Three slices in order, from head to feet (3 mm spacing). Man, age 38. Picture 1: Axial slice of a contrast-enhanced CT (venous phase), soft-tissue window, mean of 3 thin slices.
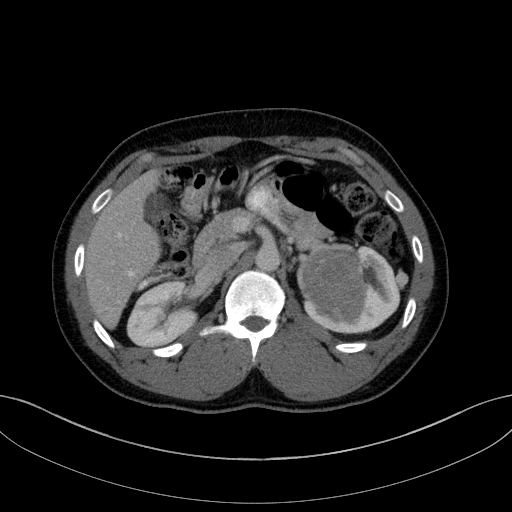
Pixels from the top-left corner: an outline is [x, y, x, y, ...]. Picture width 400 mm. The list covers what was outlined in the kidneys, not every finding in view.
Right kidney: 61 mm in long axis; outline [178, 281, 183, 283, 185, 294, 180, 304, 196, 313, 196, 321, 166, 344, 146, 347, 134, 344, 128, 335, 127, 325, 135, 302, 141, 294, 161, 283]. The picture shows a tumor in the left kidney, 62 mm in long axis; outline [324, 246, 347, 248, 356, 252, 360, 262, 365, 297, 357, 315, 346, 318, 325, 313, 303, 297, 298, 273, 301, 262, 310, 252]. Left kidney: outline [348, 247, 372, 248, 386, 258, 393, 269, 399, 292, 396, 310, 371, 330, 360, 333, 333, 331, 314, 322, 304, 309, 304, 298, 325, 313, 346, 319, 359, 314, 366, 289, 359, 255].
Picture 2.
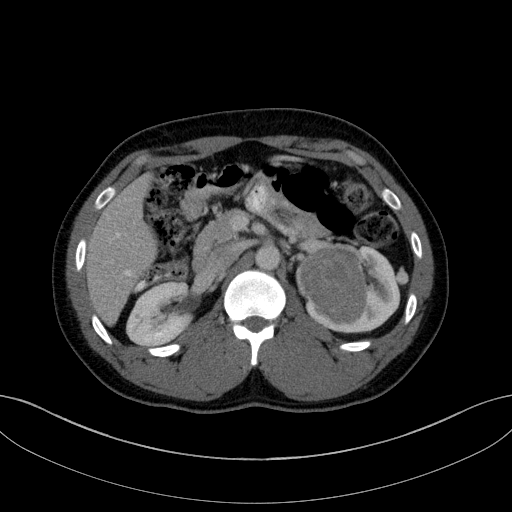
The picture shows the right kidney, 61 mm in long axis; outline [160, 283, 185, 283, 185, 297, 172, 304, 191, 314, 192, 319, 173, 340, 159, 345, 145, 346, 130, 340, 126, 324, 138, 297]. A tumor in the left kidney is seen (64 × 55 mm); outline [326, 245, 347, 247, 356, 252, 366, 288, 365, 303, 359, 317, 353, 320, 342, 321, 325, 314, 313, 302, 301, 296, 297, 273, 299, 265, 309, 252]. The picture shows the left kidney, outline [348, 247, 370, 247, 386, 256, 394, 270, 399, 302, 394, 314, 372, 330, 363, 332, 336, 331, 316, 322, 306, 310, 307, 300, 325, 314, 342, 322, 353, 321, 360, 316, 367, 298, 366, 278, 357, 252].
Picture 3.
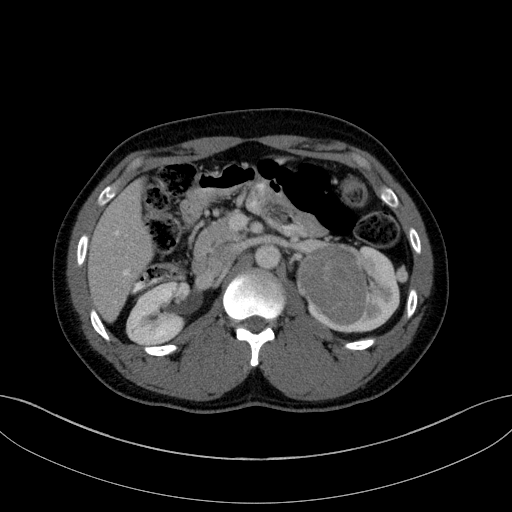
The right kidney is seen (61 mm in long axis); outline [161, 283, 185, 283, 188, 290, 184, 298, 172, 302, 184, 320, 180, 332, 170, 340, 158, 344, 143, 345, 133, 342, 126, 332, 126, 325, 138, 297]. The picture shows a tumor in the left kidney, 64 × 53 mm; outline [327, 244, 348, 246, 356, 253, 365, 276, 366, 299, 364, 309, 358, 319, 351, 322, 343, 322, 327, 315, 305, 299, 299, 290, 297, 275, 301, 261, 310, 252]. The picture shows the left kidney, outline [348, 246, 358, 249, 366, 246, 381, 252, 391, 260, 395, 270, 399, 291, 396, 310, 386, 322, 368, 331, 334, 330, 312, 317, 307, 305, 308, 300, 326, 315, 344, 323, 354, 322, 362, 315, 367, 299, 366, 277, 356, 254].
The tumor in the left kidney proved to be chromophobe RCC.